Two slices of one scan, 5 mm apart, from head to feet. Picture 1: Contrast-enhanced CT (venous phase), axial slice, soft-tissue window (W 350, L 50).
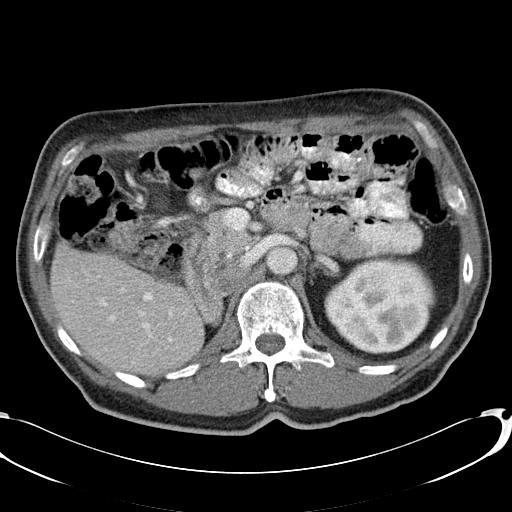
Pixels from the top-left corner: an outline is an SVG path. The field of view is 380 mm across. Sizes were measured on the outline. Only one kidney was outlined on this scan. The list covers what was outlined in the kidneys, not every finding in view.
The left kidney is seen (8.3 cm in long axis, averaging 130 HU); outline M401 260L414 263L430 280L435 299L429 309L425 326L413 341L396 351L373 353L357 348L343 338L325 313L324 300L327 291L356 266L367 261Z.
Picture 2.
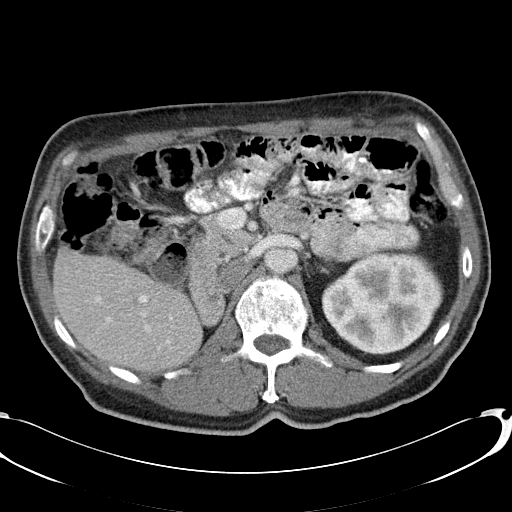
The left kidney is seen (9.1 × 7.5 cm); outline M374 254L417 255L423 257L432 268L443 291L441 302L432 319L418 338L399 350L382 354L365 352L341 338L323 312L321 299L324 288L345 274L356 262Z.